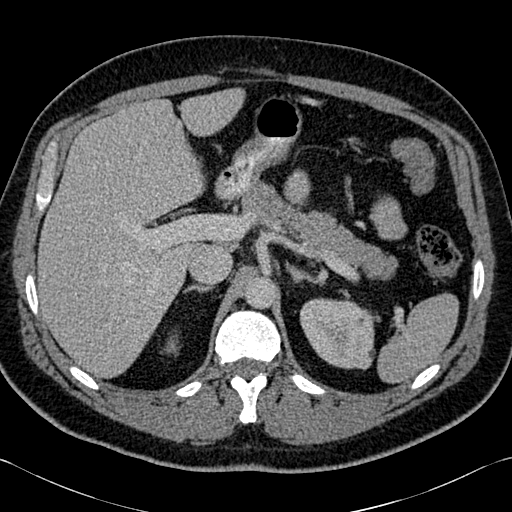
Picture 1: Contrast-enhanced CT, axial slice, soft-tissue window.
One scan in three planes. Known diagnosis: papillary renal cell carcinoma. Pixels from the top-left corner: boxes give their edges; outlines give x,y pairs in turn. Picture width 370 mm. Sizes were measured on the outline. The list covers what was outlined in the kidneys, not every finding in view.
FINDINGS:
1. The picture shows the right kidney, 14 mm in long axis; outline (174,335,176,340,176,352,167,352,164,349,169,337).
2. The left kidney is seen (65 × 47 mm); outline (314,299,350,301,367,310,372,315,373,349,367,351,368,357,372,359,369,366,364,368,340,367,319,356,310,345,300,323,300,311,303,304).
3. Left renal cyst: 7 × 6 mm; box (left=368, top=350, right=375, bottom=357).
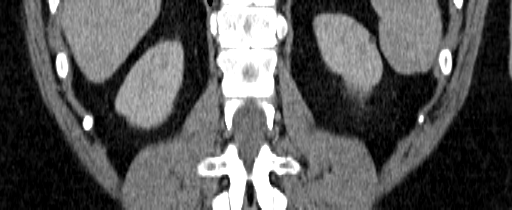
Picture 2: Coronal reformat of a contrast-enhanced CT, soft-tissue window.
FINDINGS:
1. The picture shows the right kidney, 70 × 41 mm; outline (175,39,182,45,183,73,169,115,162,123,147,129,134,126,115,109,119,88,146,50,160,41).
2. The left kidney is seen (69 × 38 mm); outline (319,14,345,14,352,17,369,34,368,43,375,45,382,64,382,73,377,84,363,98,349,93,339,75,334,73,326,65,313,28,313,19).
3. A left renal cyst is seen (7 × 7 mm); box (left=368, top=36, right=375, bottom=43).
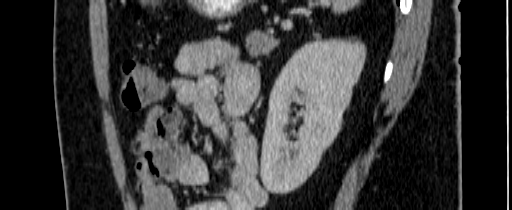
Picture 3: Sagittal reformat of a contrast-enhanced CT, soft-tissue window (W 350, L 50).
FINDINGS:
1. The left kidney is seen (127 mm in long axis); outline (348,39,351,44,361,42,365,47,364,63,352,88,349,104,341,117,339,131,323,152,317,167,297,189,289,192,270,192,263,184,260,175,260,159,270,94,286,61,296,50,309,41).
2. A left renal cyst is seen (7 × 6 mm); box (left=350, top=36, right=357, bottom=43).
Whole left renal cyst: 7 × 6 mm across and 6 mm from top to bottom; volume about 0.1 mL.